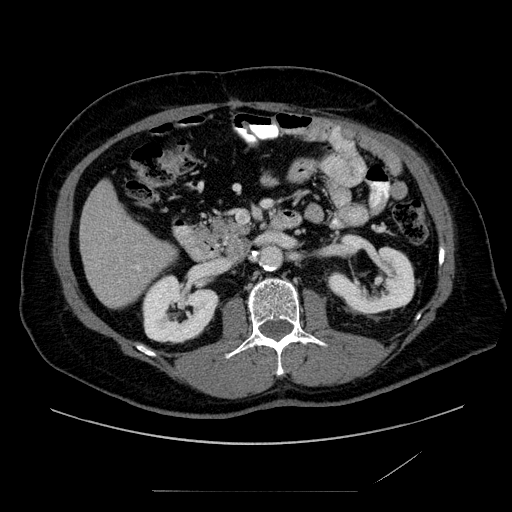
Picture 1: Axial slice of a contrast-enhanced CT, soft-tissue window (W 400, L 90).
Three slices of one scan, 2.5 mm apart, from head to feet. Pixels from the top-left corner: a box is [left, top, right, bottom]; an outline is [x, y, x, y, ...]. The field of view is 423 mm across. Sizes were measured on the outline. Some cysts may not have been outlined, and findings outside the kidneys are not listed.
The right kidney is seen (68 × 56 mm); outline [167, 275, 173, 275, 180, 282, 189, 281, 210, 289, 218, 298, 207, 325, 197, 336, 181, 342, 151, 339, 143, 327, 143, 298, 153, 282]. Left kidney: outline [383, 247, 404, 253, 413, 270, 414, 290, 411, 299, 403, 306, 376, 313, 364, 313, 352, 309, 330, 290, 328, 278, 331, 272, 338, 271, 350, 280, 355, 274, 363, 274, 358, 276, 357, 279, 370, 292, 371, 285, 380, 272, 371, 258, 372, 253].
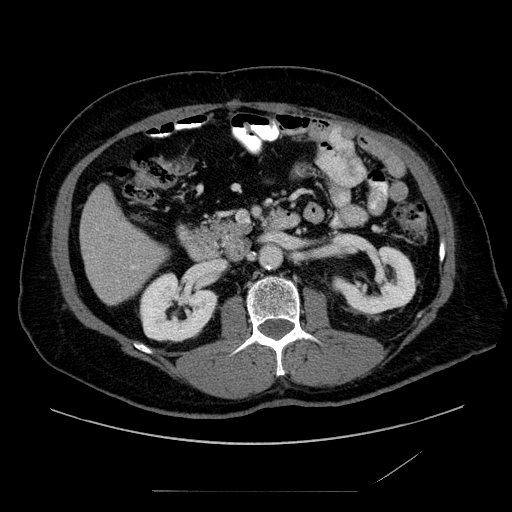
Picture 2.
The right kidney is seen (68 mm in long axis); outline [167, 272, 172, 272, 179, 280, 182, 278, 196, 282, 216, 296, 211, 317, 201, 331, 178, 341, 146, 337, 139, 313, 144, 288]. Left kidney (part 1 of 2): 7 mm in long axis; box [357, 272, 364, 276]. The picture shows the left kidney (part 2 of 2), outline [384, 246, 404, 253, 412, 265, 416, 286, 411, 300, 403, 306, 376, 313, 365, 313, 350, 307, 343, 295, 332, 287, 333, 277, 338, 276, 351, 283, 358, 281, 367, 283, 368, 294, 379, 291, 375, 283, 376, 269, 370, 255].
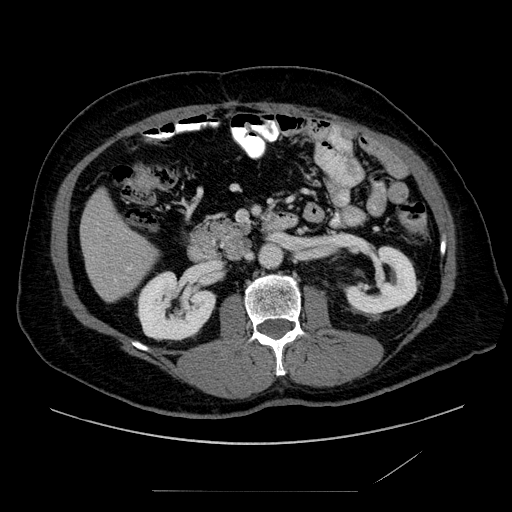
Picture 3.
The picture shows the right kidney, 67 mm in long axis; outline [163, 271, 172, 271, 178, 279, 182, 276, 198, 283, 215, 296, 209, 318, 189, 337, 154, 339, 143, 332, 137, 314, 139, 293, 147, 281]. Left kidney (part 1 of 2): 8 mm in long axis; box [355, 271, 363, 275]. The picture shows the left kidney (part 2 of 2), outline [382, 246, 402, 252, 415, 272, 417, 289, 413, 298, 401, 306, 377, 313, 364, 312, 350, 305, 342, 285, 358, 282, 372, 286, 375, 283, 376, 270, 370, 255].